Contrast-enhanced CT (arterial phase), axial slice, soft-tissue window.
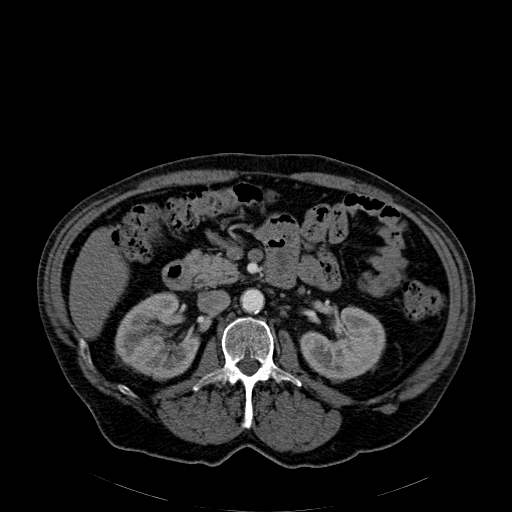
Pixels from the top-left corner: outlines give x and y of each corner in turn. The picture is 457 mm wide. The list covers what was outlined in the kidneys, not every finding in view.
| Finding | Details | Position |
|---|---|---|
| Right kidney | 80 × 75 mm | <outline>170 292 178 298 185 318 181 323 172 326 176 331 168 339 179 341 180 340 177 338 178 335 192 326 199 335 200 342 191 364 186 370 176 376 157 380 125 364 116 353 114 341 119 324 130 308 153 294</outline> |
| Left kidney | 77 × 62 mm | <outline>344 308 360 308 377 318 384 331 384 347 376 363 360 375 343 380 329 378 314 370 301 350 300 340 302 335 308 331 315 331 335 340 335 331 329 327 330 320</outline> |